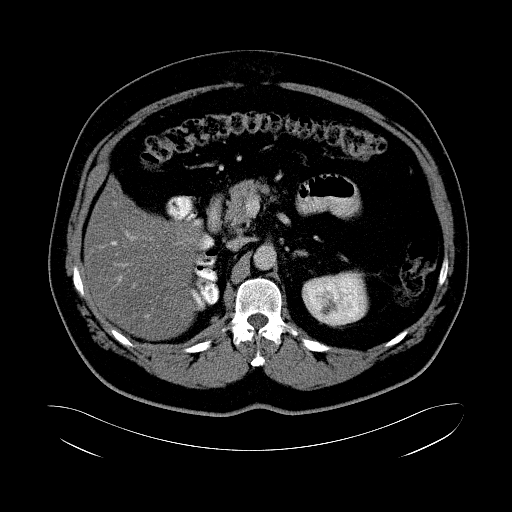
Picture 1: Axial slice of a contrast-enhanced CT (venous phase), soft-tissue window.
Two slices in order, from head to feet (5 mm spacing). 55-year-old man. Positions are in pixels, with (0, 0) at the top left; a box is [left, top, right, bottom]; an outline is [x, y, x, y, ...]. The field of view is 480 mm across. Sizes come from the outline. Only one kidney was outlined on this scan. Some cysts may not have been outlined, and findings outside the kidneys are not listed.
Region outlined as a mass in the upper pole of the left kidney: box [321, 306, 329, 313]. Left kidney: 66 mm in long axis; outline [350, 270, 361, 273, 365, 284, 368, 307, 365, 315, 356, 321, 344, 325, 327, 325, 318, 321, 306, 308, 302, 298, 302, 286, 305, 281, 311, 278].
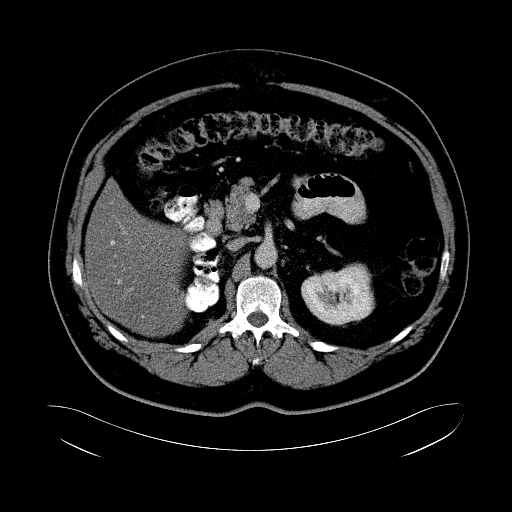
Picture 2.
The picture shows the left kidney, 72 × 63 mm; outline [355, 262, 365, 264, 370, 274, 375, 303, 368, 316, 358, 321, 333, 325, 310, 312, 301, 293, 302, 282, 305, 278, 325, 270, 341, 270].